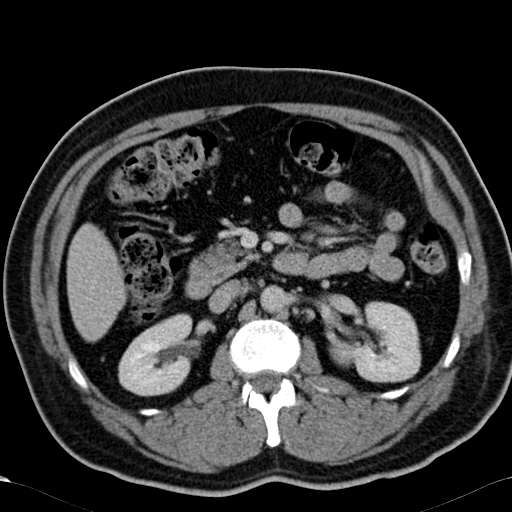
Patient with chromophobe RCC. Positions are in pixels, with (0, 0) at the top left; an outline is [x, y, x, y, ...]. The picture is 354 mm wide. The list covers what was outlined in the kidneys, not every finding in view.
The picture shows the right kidney, 6.8 × 4.6 cm; outline [177, 313, 187, 313, 192, 321, 188, 337, 195, 338, 189, 372, 182, 384, 168, 393, 148, 396, 133, 393, 120, 385, 119, 362, 133, 338]. The picture shows the left kidney, 6.5 × 5.6 cm; outline [374, 300, 406, 309, 417, 325, 420, 366, 418, 372, 404, 381, 374, 382, 364, 379, 353, 364, 339, 365, 330, 354, 331, 338, 335, 336, 347, 340, 341, 331, 344, 326, 357, 329, 354, 321, 359, 310, 362, 312, 366, 304].
Axial slice of a contrast-enhanced CT, soft-tissue window.